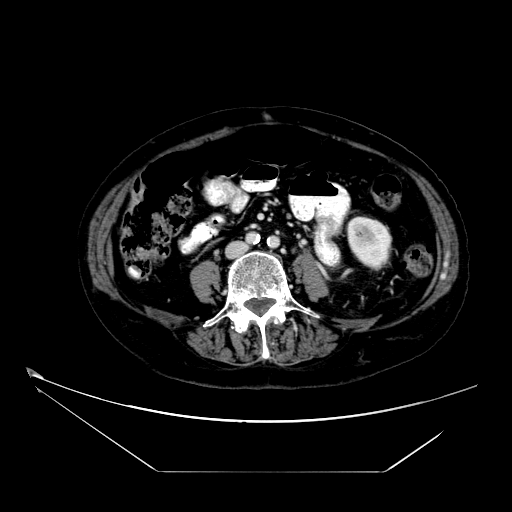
Axial slice of a contrast-enhanced CT, soft-tissue window.
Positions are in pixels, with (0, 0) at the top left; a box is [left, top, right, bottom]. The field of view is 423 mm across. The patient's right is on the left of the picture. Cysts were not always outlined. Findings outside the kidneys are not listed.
[{"finding": "left kidney", "details": "4.9 × 3.6 cm", "box": "[347, 216, 391, 270]"}]